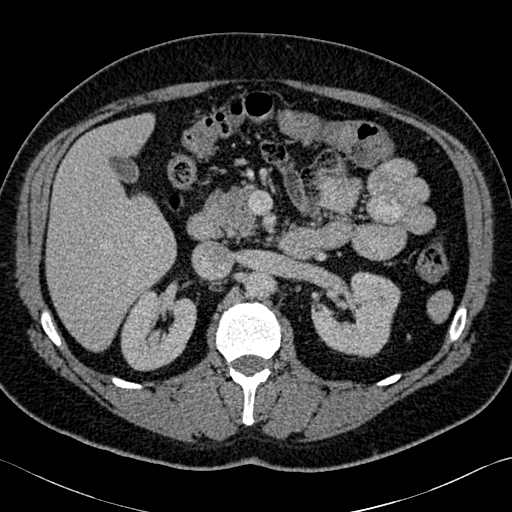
Picture 1: Contrast-enhanced CT, axial slice, soft-tissue window (W 350, L 50).
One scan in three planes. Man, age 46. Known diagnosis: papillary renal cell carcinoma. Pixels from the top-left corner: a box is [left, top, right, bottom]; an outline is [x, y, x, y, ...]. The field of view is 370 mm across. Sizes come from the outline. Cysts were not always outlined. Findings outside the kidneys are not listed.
The right kidney is seen (64 × 48 mm, about 90 HU); outline [147, 292, 154, 292, 158, 296, 169, 293, 176, 300, 190, 299, 195, 305, 196, 319, 182, 353, 168, 363, 153, 369, 142, 371, 134, 368, 123, 356, 121, 333, 131, 310, 141, 296]. The picture shows a cyst in the left kidney, 8 mm in long axis; box [312, 303, 322, 311]. The picture shows the left kidney, mean 95 HU; outline [360, 272, 388, 279, 400, 292, 387, 340, 381, 350, 371, 356, 348, 354, 330, 348, 315, 330, 311, 318, 311, 305, 314, 311, 320, 312, 323, 307, 320, 303, 332, 310, 338, 322, 354, 322, 353, 312, 357, 305, 350, 304, 349, 298, 351, 279, 353, 275].
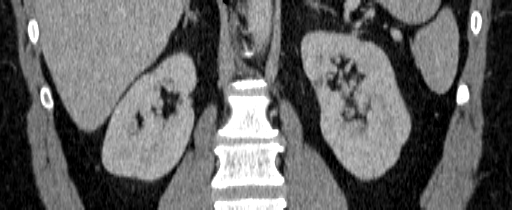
Picture 2: Contrast-enhanced CT, coronal reformat, soft-tissue window (W 350, L 50).
The picture shows the right kidney, 104 × 59 mm, averaging 95 HU; outline [188, 53, 193, 61, 196, 81, 190, 95, 192, 128, 181, 156, 167, 173, 152, 181, 110, 173, 104, 165, 102, 150, 107, 127, 118, 103, 139, 77, 152, 71, 169, 55]. Cyst in the left kidney: 8 × 5 mm; box [313, 78, 322, 85]. The left kidney is seen (117 × 64 mm, about 90 HU); outline [313, 30, 325, 30, 329, 33, 351, 33, 361, 41, 371, 41, 377, 44, 388, 58, 396, 85, 408, 111, 410, 128, 399, 156, 380, 176, 362, 179, 340, 162, 325, 139, 321, 128, 321, 108, 317, 94, 304, 71, 301, 56, 301, 41, 306, 33].
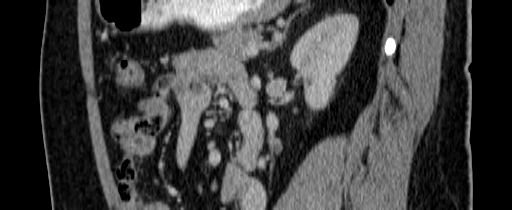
Picture 3: Sagittal reformat of a contrast-enhanced CT, soft-tissue window (W 350, L 50).
A cyst in the left kidney is seen (6 × 4 mm); box [304, 78, 311, 85]. Left kidney: 76 mm in long axis, mean 95 HU; outline [338, 11, 344, 14, 353, 14, 358, 20, 353, 49, 347, 62, 335, 77, 333, 92, 327, 104, 318, 110, 313, 110, 307, 104, 302, 78, 291, 63, 292, 50, 308, 28, 324, 17, 330, 17].
In three dimensions the cyst in the left kidney is 8 × 6 × 6 mm (long axis, short axis, height), with a volume near 0.2 mL.